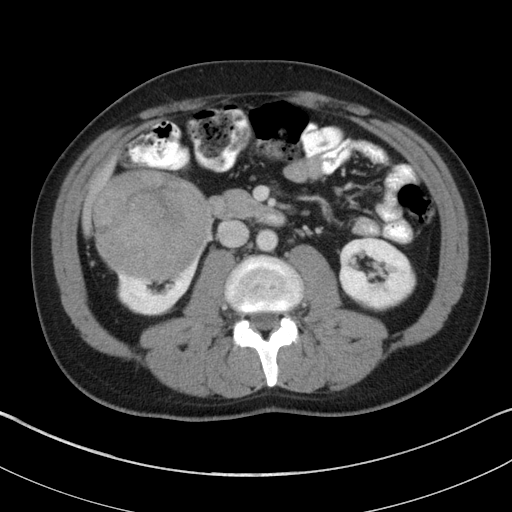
Picture 1: Axial slice of a venous-phase CT, soft-tissue window (W 400, L 50).
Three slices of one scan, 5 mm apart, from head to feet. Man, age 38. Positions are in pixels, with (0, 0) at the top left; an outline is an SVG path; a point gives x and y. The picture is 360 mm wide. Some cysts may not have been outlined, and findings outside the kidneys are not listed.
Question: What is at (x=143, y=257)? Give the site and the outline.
Answer: Mass in the right kidney, 8.7 × 7.8 cm; outline M130 171L174 174L192 182L204 195L212 219L211 237L202 253L176 277L159 281L127 277L111 270L100 256L95 241L93 205L99 192L113 176Z.
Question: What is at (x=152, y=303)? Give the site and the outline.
Answer: Right kidney; outline M201 254L188 289L166 313H135L119 302L117 296V274L144 282L173 279Z.
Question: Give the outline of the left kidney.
Answer: Outline M364 238L380 239L393 245L410 262L415 276L413 290L398 304L380 310L358 304L344 292L340 284V254L343 245Z, 5.9 × 4.8 cm.
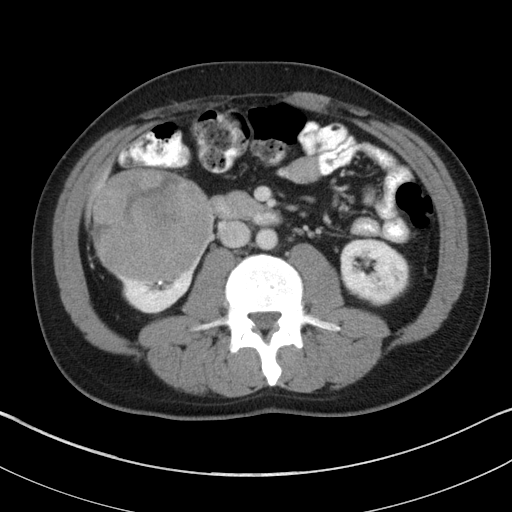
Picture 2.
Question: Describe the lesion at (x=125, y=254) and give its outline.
Answer: Mass in the right kidney, 8.9 × 8.1 cm; outline M135 168L174 173L195 183L206 196L213 216L212 237L190 269L172 281L160 280L150 283L118 277L103 266L96 253L91 235L92 201L95 194L112 176Z.
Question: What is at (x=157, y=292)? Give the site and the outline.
Answer: Right kidney; outline M201 256L186 292L172 306L159 313H143L131 306L123 297L122 283L117 277L145 284L160 280L172 282L189 270Z.
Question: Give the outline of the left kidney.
Answer: Outline M357 239H373L386 242L406 261L409 268V285L398 298L381 305H374L356 297L344 286L341 279L340 255L343 246Z, 5.4 × 4.4 cm.
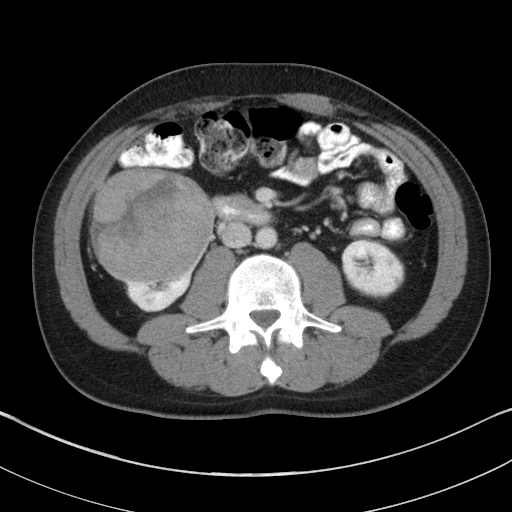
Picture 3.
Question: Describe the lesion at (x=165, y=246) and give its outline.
Answer: Mass in the right kidney, 9.0 cm in long axis; outline M149 168L179 173L193 180L208 197L214 216L212 236L193 266L170 282L122 281L101 266L94 252L90 230L93 198L107 179L117 173Z.
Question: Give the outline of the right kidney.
Answer: Outline M198 260L186 291L169 306L157 311H146L128 297L123 282L170 283L188 271Z.
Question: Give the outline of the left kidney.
Answer: Outline M364 239L378 241L387 246L403 266V280L400 287L382 298L371 297L352 288L343 273L341 259L344 248L350 242Z, 4.8 × 3.8 cm.
The mass in the right kidney proved to be chromophobe RCC.